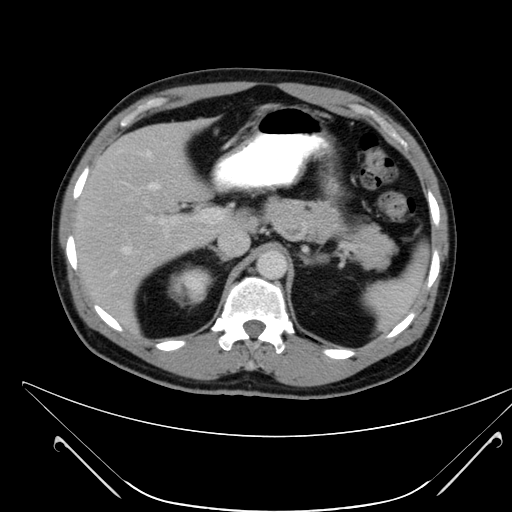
Picture 1: Contrast-enhanced CT (venous phase), axial slice, soft-tissue window (W 350, L 50).
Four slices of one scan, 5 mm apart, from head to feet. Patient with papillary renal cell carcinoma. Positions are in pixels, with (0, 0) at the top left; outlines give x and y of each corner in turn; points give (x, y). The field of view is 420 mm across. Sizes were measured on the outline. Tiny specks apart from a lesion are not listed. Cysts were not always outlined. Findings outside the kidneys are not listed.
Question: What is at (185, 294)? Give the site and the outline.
Answer: Right kidney, 39 × 32 mm; <outline>187 266 200 266 209 271 212 282 205 298 200 303 193 304 180 303 168 293 171 274 180 272</outline>.
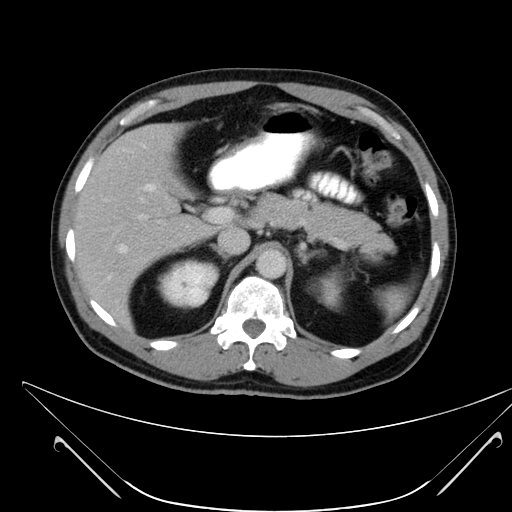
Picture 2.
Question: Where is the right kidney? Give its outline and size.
Answer: <outline>192 258 212 262 218 266 217 281 207 301 197 307 183 308 164 302 156 287 158 276 174 262</outline>, 54 mm in long axis.
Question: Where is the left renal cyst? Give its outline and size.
Answer: <outline>315 277 322 277 325 286 324 293 318 298 315 297 314 294 309 293 307 291 307 287 311 279</outline>, 18 mm in long axis, mean −5 HU.
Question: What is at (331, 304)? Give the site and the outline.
Answer: Left kidney, 34 × 20 mm, averaging 40 HU; <outline>335 269 343 272 345 280 344 289 341 294 342 300 337 310 327 307 318 300 326 290 322 276</outline>.
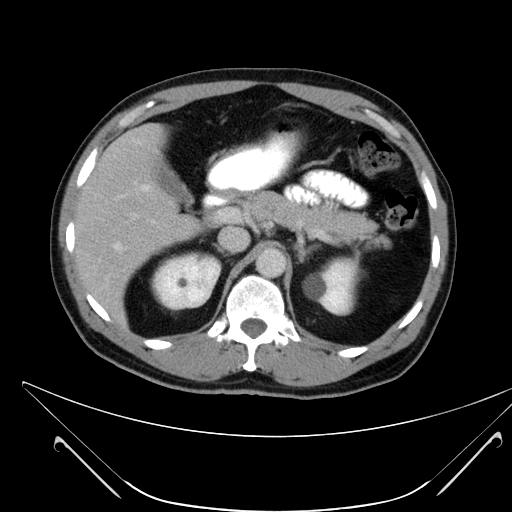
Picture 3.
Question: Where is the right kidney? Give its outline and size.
Answer: <outline>196 251 218 258 221 267 218 280 205 303 174 311 155 300 151 279 155 269 165 258</outline>, 62 × 48 mm.
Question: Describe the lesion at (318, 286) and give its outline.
Answer: Left renal cyst, 24 mm in long axis, mean 10 HU; <outline>316 272 319 272 322 275 326 286 325 293 317 300 307 297 304 293 303 287 305 277</outline>.
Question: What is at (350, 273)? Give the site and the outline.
Answer: Left kidney, 50 × 32 mm; <outline>336 257 351 257 358 259 359 268 356 302 350 313 333 314 316 301 323 296 327 289 326 281 320 271 326 262</outline>.
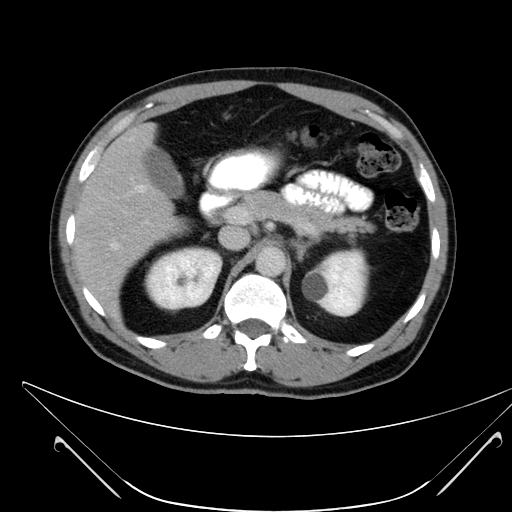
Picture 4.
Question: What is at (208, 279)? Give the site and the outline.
Answer: Right kidney, 69 × 51 mm, mean 150 HU; <outline>191 246 204 247 218 251 222 261 221 269 212 292 204 303 195 307 172 311 158 307 149 298 145 291 144 279 150 265 157 257 168 251</outline>.
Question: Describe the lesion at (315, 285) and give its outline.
Answer: Left renal cyst, 25 × 21 mm, averaging 10 HU; <outline>310 272 319 272 322 273 325 278 328 287 327 293 321 299 316 301 307 299 304 295 302 288 304 277 306 273</outline>.
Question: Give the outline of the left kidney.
Answer: <outline>350 249 363 251 369 268 365 302 355 314 340 316 328 313 315 302 329 291 326 278 319 271 310 271 331 252</outline>, 59 × 52 mm.